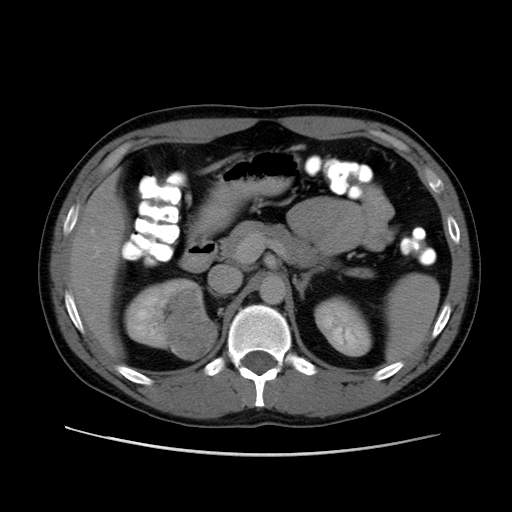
Picture 1: Axial slice of a contrast-enhanced CT, soft-tissue window (W 450, L 110).
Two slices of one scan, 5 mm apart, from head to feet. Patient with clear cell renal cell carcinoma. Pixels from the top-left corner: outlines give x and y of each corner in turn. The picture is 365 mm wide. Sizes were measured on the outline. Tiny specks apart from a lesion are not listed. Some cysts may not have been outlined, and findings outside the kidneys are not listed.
The right kidney is seen (about 145 HU); <outline>180 278 200 285 203 304 194 291 185 288 177 291 165 304 162 327 169 349 139 343 127 335 123 319 124 311 144 287</outline>. A mass in the upper pole of the right kidney is seen (5.2 × 4.0 cm, averaging 85 HU); <outline>185 289 194 291 209 319 218 327 213 346 195 360 182 359 170 351 163 327 166 304 178 291</outline>. The picture shows the left kidney, 5.0 × 3.2 cm, about 145 HU; <outline>340 296 358 307 367 323 371 345 365 355 346 356 330 346 313 315 319 302</outline>.
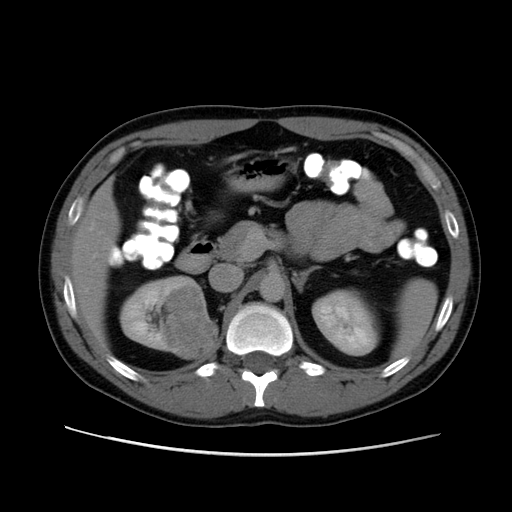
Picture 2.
The right kidney is seen (about 145 HU); <outline>186 276 201 287 204 299 199 291 189 286 169 292 163 306 161 334 172 352 147 347 125 336 119 316 126 297 148 281</outline>. The picture shows a mass in the upper pole of the right kidney, 5.3 × 4.0 cm, about 90 HU; <outline>181 287 199 291 210 318 218 327 214 345 195 359 183 359 174 354 162 334 166 299 171 291</outline>. Left kidney: 5.6 × 4.2 cm, averaging 150 HU; <outline>351 288 359 291 375 312 380 337 376 348 363 356 351 356 332 346 323 337 312 318 311 307 313 302 335 289</outline>.